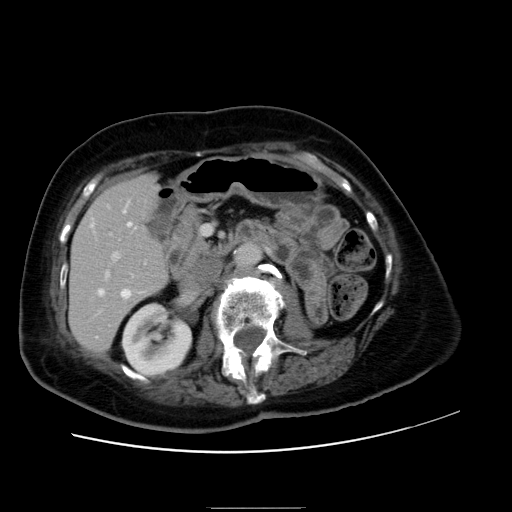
TECHNIQUE: Contrast-enhanced CT (venous phase), axial slice, soft-tissue window (W 400, L 90).
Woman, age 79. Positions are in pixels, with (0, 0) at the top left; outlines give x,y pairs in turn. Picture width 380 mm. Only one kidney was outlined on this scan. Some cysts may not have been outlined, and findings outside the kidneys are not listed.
FINDINGS: Right kidney: 56 × 52 mm; outline (155,302,168,308,188,323,192,339,191,346,180,366,162,374,149,376,134,370,128,363,121,342,124,327,129,317,142,306).